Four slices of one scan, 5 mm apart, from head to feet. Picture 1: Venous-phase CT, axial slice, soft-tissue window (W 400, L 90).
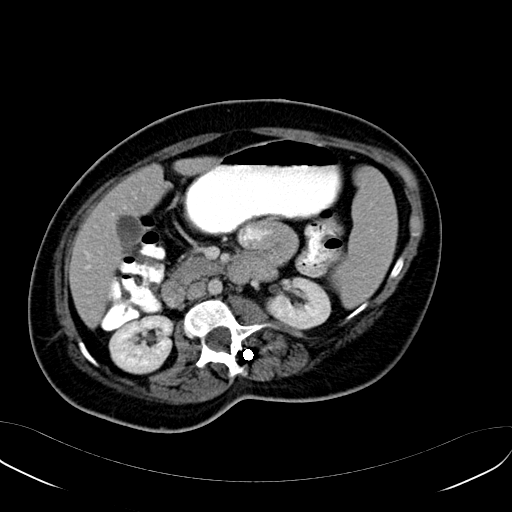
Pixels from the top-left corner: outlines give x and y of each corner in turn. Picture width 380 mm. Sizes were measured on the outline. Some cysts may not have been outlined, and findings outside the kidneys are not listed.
The right kidney is seen (53 × 41 mm); <outline>144 316 168 317 173 324 170 336 172 345 159 368 146 373 133 373 113 362 109 343 113 332</outline>. Left kidney: 48 × 38 mm; <outline>300 277 323 288 328 297 330 310 321 323 298 328 274 317 267 308 268 301 287 280</outline>.
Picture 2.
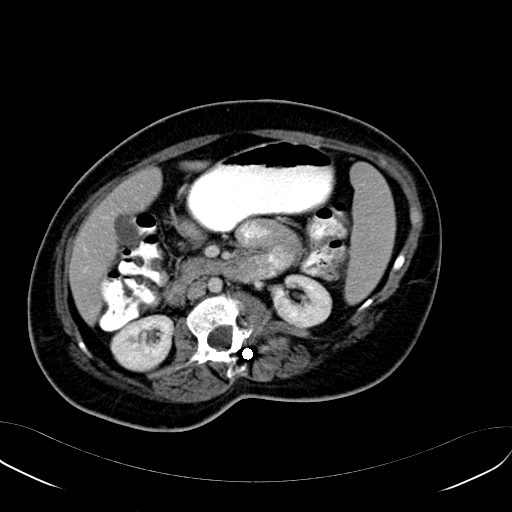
The picture shows the right kidney, 51 mm in long axis; <outline>155 314 170 318 173 324 171 346 157 366 137 371 122 366 115 359 110 348 114 334 127 324</outline>. The left kidney is seen (46 mm in long axis); <outline>301 275 325 288 331 301 330 311 316 324 297 326 277 313 272 292 283 284 286 277</outline>.
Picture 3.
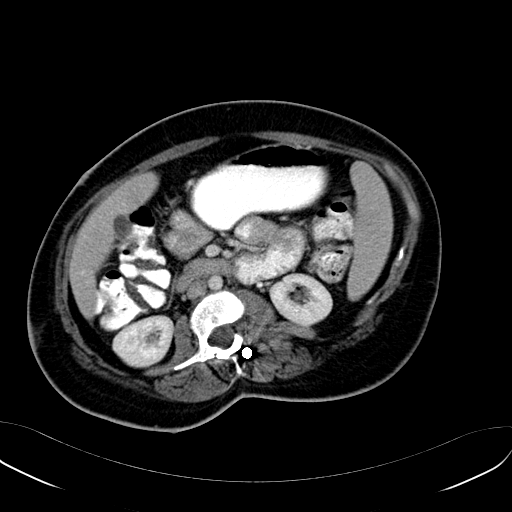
The right kidney is seen (49 × 35 mm); <outline>154 315 168 316 173 324 172 338 168 350 159 361 146 367 134 367 124 363 112 347 114 336 124 327</outline>. The picture shows the left kidney, 47 × 36 mm; <outline>287 275 307 275 328 291 331 299 330 310 314 323 296 323 276 309 271 298 271 288</outline>.
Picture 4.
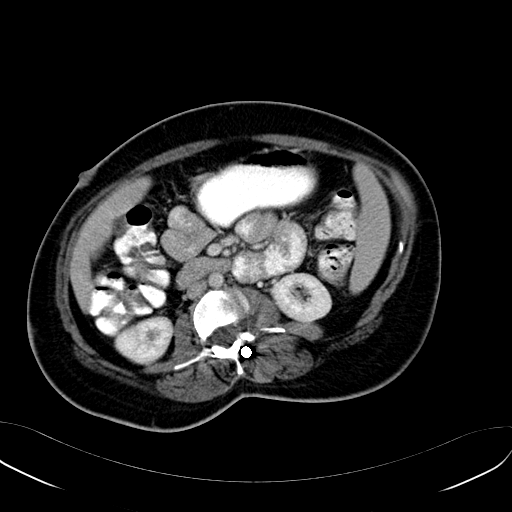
The picture shows the right kidney, 46 mm in long axis; <outline>161 316 171 322 172 334 166 350 159 358 150 363 141 364 128 359 114 345 115 339 122 330 142 320</outline>. The left kidney is seen (46 × 35 mm); <outline>290 274 311 275 328 291 330 307 324 315 314 320 294 319 276 304 272 293 274 285</outline>.